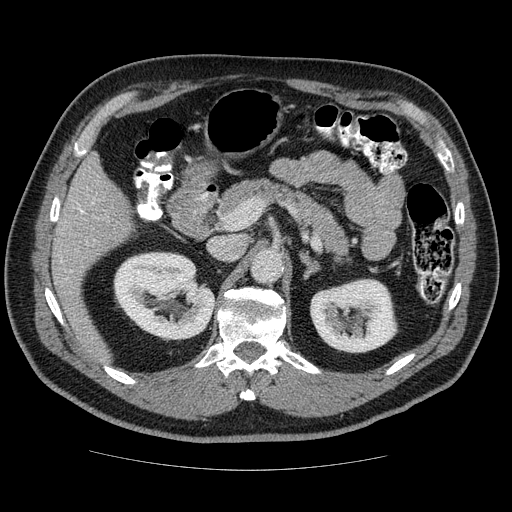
Picture 1: Axial slice of a venous-phase CT, soft-tissue window (W 400, L 50).
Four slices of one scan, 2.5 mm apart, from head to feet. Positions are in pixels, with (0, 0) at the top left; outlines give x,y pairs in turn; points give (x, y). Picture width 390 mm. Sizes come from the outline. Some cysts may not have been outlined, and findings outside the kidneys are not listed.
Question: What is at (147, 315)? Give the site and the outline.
Answer: Right kidney, 8.1 × 6.5 cm; outline (147,252,170,252,189,259,195,266,198,285,209,288,214,295,212,313,206,327,192,337,178,340,162,339,143,330,125,314,115,296,114,277,120,264,131,256).
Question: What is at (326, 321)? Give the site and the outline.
Answer: Left kidney, 7.0 cm in long axis; outline (362,279,379,282,390,295,397,324,396,334,384,344,368,351,342,351,326,344,318,334,310,314,310,303,314,293).
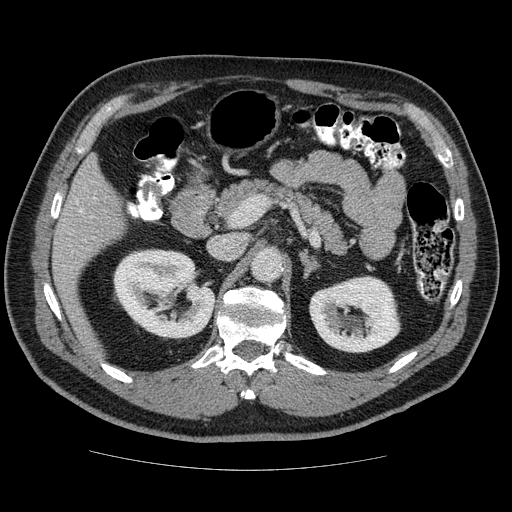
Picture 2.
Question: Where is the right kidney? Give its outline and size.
Answer: Outline (151,248,177,251,191,258,195,267,198,286,210,288,214,294,212,312,206,325,200,332,188,337,167,338,146,330,135,322,118,301,114,289,114,273,121,258,131,251), 8.2 cm in long axis.
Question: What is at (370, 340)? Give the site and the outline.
Answer: Left kidney, 7.3 cm in long axis; outline (369,276,382,281,390,288,400,323,399,333,385,345,369,351,343,351,325,343,309,313,312,294,355,277).
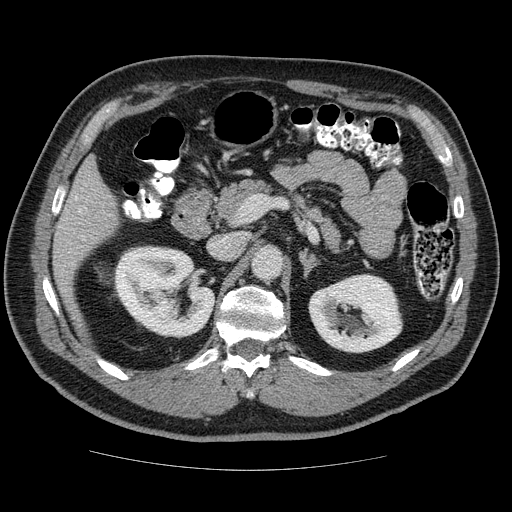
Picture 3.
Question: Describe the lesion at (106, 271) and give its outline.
Answer: Outer part of the right renal mass, 1.9 × 1.2 cm; outline (97,263,104,263,112,270,112,279,108,284,99,281,95,267).
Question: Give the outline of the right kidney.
Answer: Outline (151,245,186,253,193,263,200,286,211,288,214,294,212,310,204,327,190,335,176,337,160,335,137,322,121,302,113,283,114,269,124,250,135,246), 8.4 cm in long axis.
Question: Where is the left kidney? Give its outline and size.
Answer: Outline (366,274,378,277,393,288,402,320,401,332,386,344,369,351,344,351,327,344,317,332,309,314,308,305,312,294,318,289,355,275), 7.5 × 6.2 cm.
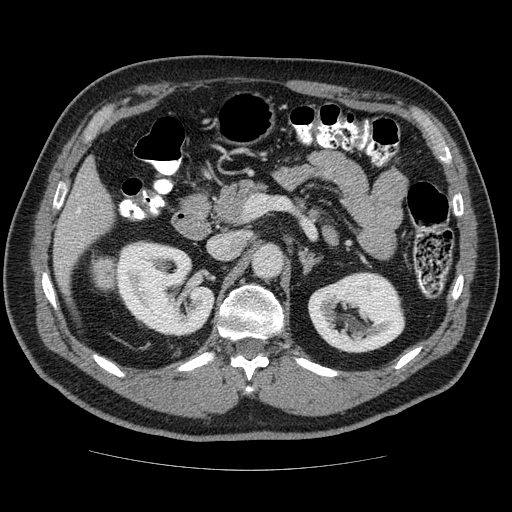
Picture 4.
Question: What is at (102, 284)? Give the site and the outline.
Answer: Edge of the right renal mass, 3.0 × 2.3 cm; outline (103,254,113,257,116,260,115,287,107,292,98,290,87,273,87,266,91,259,97,260).
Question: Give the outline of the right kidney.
Answer: Outline (146,241,176,248,189,256,192,266,188,277,193,275,200,285,210,288,214,297,210,313,200,329,184,335,166,335,149,328,130,313,116,288,117,260,124,245), 8.6 cm in long axis, averaging 155 HU.
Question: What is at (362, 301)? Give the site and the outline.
Answer: Left kidney, 7.6 × 6.2 cm; outline (352,274,379,275,397,292,404,318,402,332,386,345,369,351,344,351,330,345,317,332,309,315,308,302,312,293).